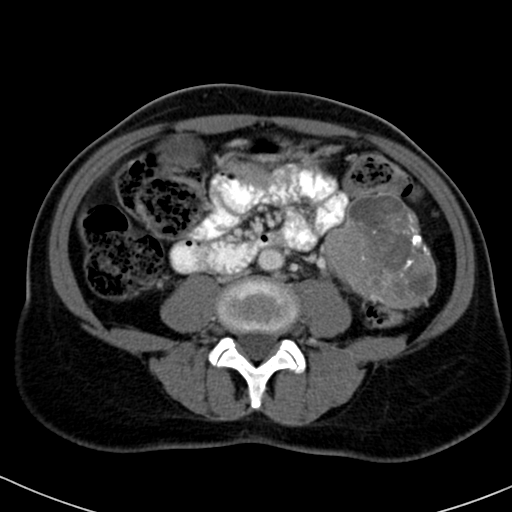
Picture 1: Venous-phase CT, axial slice, soft-tissue window (W 450, L 110).
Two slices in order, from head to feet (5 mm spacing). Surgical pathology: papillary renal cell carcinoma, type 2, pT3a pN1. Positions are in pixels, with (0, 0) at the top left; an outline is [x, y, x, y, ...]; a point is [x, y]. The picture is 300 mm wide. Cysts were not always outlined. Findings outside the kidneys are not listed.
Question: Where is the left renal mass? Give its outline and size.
Answer: Outline [387, 194, 398, 197, 414, 212, 421, 237, 433, 258, 437, 279, 433, 293, 421, 305, 411, 309, 395, 309, 367, 301, 344, 286, 331, 273, 321, 250, 322, 243, 330, 230, 344, 223, 349, 205, 357, 198], 7.3 cm in long axis, about 80 HU.
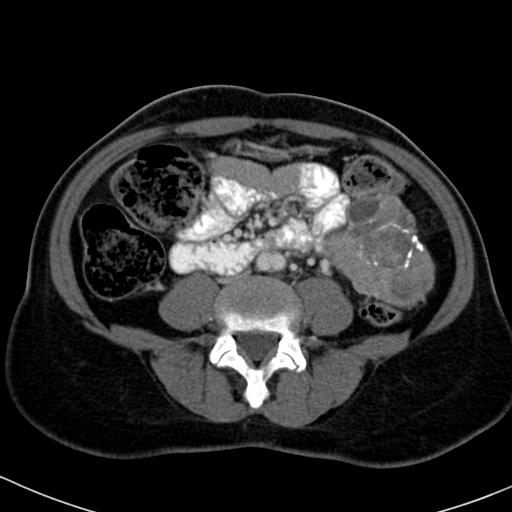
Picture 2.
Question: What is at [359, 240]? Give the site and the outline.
Answer: Left renal mass, 7.1 × 5.5 cm, mean 85 HU; outline [393, 196, 414, 216, 418, 237, 434, 266, 433, 286, 416, 305, 400, 307, 356, 291, 350, 280, 335, 268, 326, 250, 326, 243, 331, 234, 346, 227, 348, 210, 354, 201].